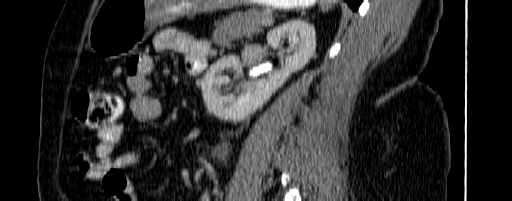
Sagittal reformat of a contrast-enhanced CT (delayed phase), soft-tissue window.
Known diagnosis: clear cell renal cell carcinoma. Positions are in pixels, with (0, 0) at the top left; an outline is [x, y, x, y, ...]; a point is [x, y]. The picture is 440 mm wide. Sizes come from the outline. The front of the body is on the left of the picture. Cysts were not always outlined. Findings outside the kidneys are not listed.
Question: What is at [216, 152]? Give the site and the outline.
Answer: Edge of the mass in the left kidney (part 1 of 2), 1.8 × 1.6 cm; outline [221, 143, 229, 144, 229, 150, 225, 162, 222, 159, 217, 159, 212, 153, 212, 149].
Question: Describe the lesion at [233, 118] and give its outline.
Answer: Edge of the mass in the left kidney (part 2 of 2), 1.6 × 0.7 cm; outline [225, 114, 230, 115, 232, 114, 235, 116, 236, 114, 242, 121, 226, 121].
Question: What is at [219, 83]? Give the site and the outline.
Answer: Left kidney; outline [299, 17, 313, 24, 316, 33, 314, 57, 302, 69, 292, 73, 260, 109, 243, 121, 236, 114, 225, 113, 226, 118, 219, 118, 209, 113, 203, 101, 201, 83, 210, 64, 223, 55, 243, 55, 250, 51, 251, 47, 262, 45, 266, 42, 266, 35, 269, 29, 287, 20].